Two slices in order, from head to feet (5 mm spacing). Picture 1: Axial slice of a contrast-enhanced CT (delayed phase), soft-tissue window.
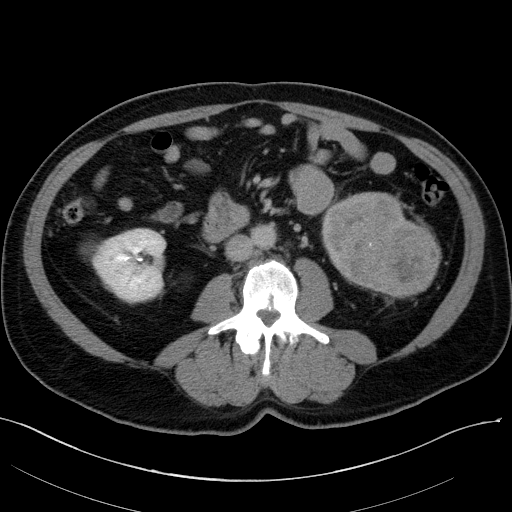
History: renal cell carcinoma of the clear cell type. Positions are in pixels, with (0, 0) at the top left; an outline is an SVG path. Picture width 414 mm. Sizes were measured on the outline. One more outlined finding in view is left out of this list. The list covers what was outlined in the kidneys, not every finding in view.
[{"finding": "outer part of the cyst in the middle part of the right kidney", "details": "2.0 cm in long axis", "outline": "M91 240L96 242L102 240L99 249L91 261L87 260L81 252V247L83 244Z"}, {"finding": "right kidney", "details": "6.5 cm in long axis", "outline": "M144 227L159 232L166 242L163 253V292L152 300L129 303L118 299L103 286L91 262L103 240L126 230Z"}, {"finding": "mass in the left kidney", "details": "10.4 × 7.7 cm", "outline": "M363 192L386 193L398 199L405 219L427 224L440 248L441 259L428 287L411 296L394 298L347 281L331 262L323 244L322 223L327 208L350 195Z"}]
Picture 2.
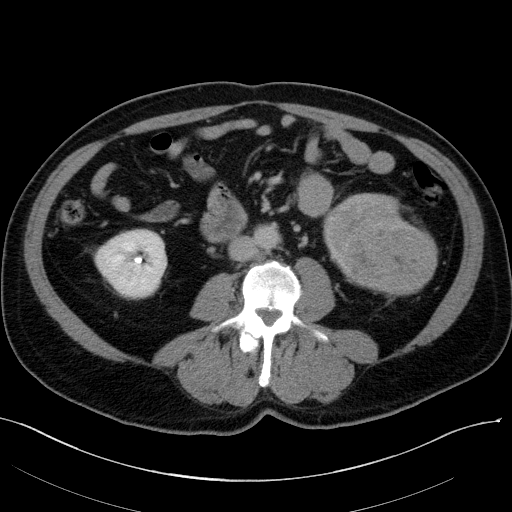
[{"finding": "right kidney", "details": "6.0 × 5.9 cm", "outline": "M146 228L163 239L167 265L159 287L153 295L136 300L126 299L117 294L100 275L94 254L98 247L122 231Z"}, {"finding": "mass in the left kidney", "details": "9.9 cm in long axis", "outline": "M374 193L397 199L399 214L404 220L423 228L435 243L437 262L433 274L418 291L395 296L348 281L331 260L325 242L323 225L327 212L344 199L356 194Z"}]